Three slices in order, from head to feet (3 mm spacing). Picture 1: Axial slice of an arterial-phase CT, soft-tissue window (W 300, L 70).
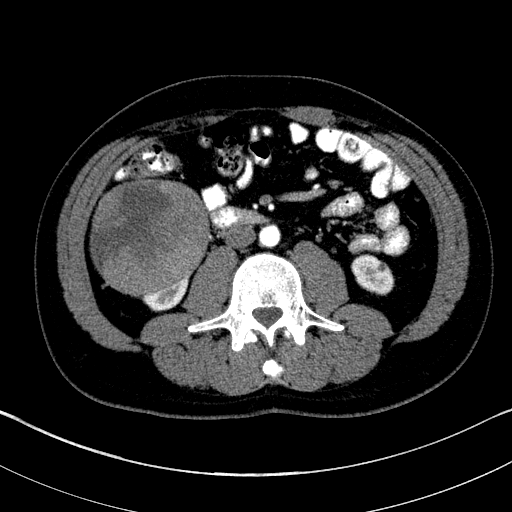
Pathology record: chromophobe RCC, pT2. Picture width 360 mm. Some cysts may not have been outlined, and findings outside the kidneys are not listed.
The picture shows a right renal mass, 90 × 84 mm, about 50 HU. The picture shows the right kidney. The left kidney is seen (34 mm in long axis, about 140 HU).
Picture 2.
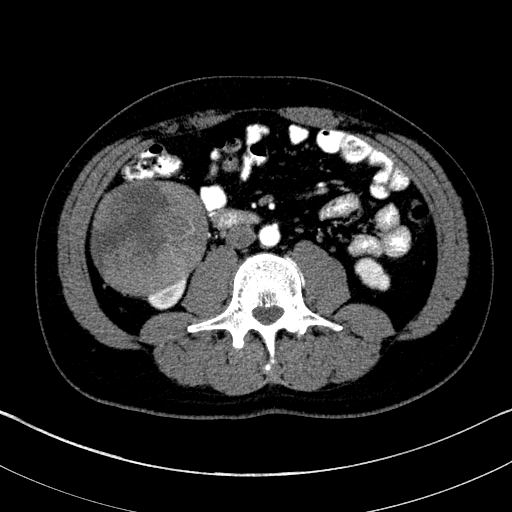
A right renal mass is seen (89 mm in long axis, mean 50 HU). The picture shows the right kidney, mean 155 HU. The picture shows the left kidney, 28 × 17 mm, mean 165 HU.
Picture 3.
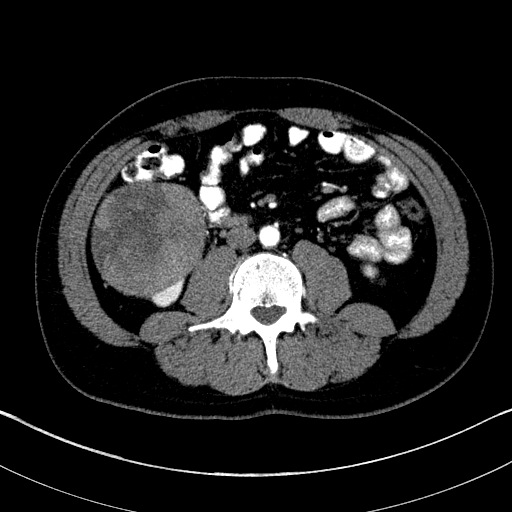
Right renal mass: 88 × 80 mm, about 50 HU. The right kidney is seen (mean 170 HU). Left kidney: 10 × 7 mm, averaging 130 HU.